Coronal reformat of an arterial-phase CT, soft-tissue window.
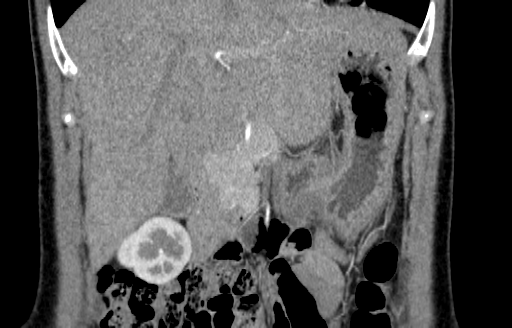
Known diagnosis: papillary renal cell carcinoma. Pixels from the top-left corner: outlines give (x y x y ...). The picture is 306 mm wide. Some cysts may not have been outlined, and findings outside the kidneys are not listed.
- Right kidney: 46 × 40 mm; outline (155 215 165 215 177 221 185 227 191 241 190 258 175 279 166 283 143 281 119 264 117 259 117 249 125 236)